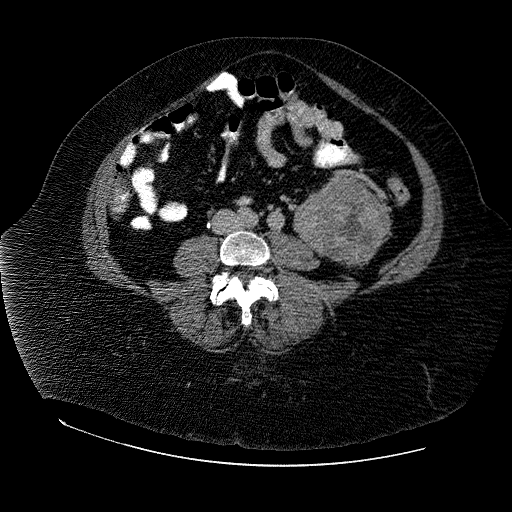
Picture 1: Contrast-enhanced CT (delayed phase), axial slice, soft-tissue window (W 400, L 90).
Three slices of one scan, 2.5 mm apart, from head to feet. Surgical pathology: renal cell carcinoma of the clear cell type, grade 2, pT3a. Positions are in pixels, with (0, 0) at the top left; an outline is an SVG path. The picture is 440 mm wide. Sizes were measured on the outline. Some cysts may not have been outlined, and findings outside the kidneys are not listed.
- Left renal mass: 85 × 79 mm, mean 70 HU; outline M335 175L353 176L364 182L387 210L391 220L387 239L373 257L360 266H347L320 256L293 229L297 207Z
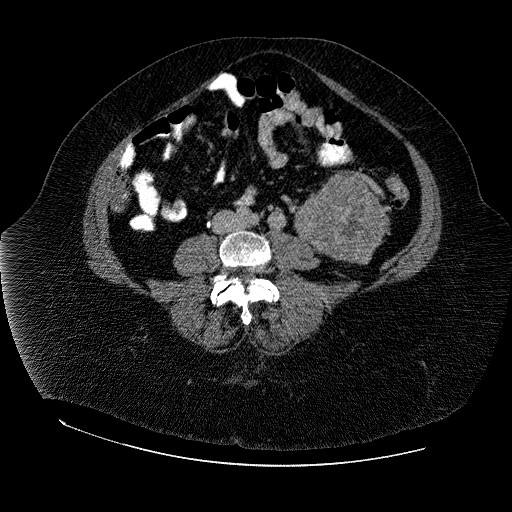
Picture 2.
- Left renal mass: 82 × 76 mm, averaging 70 HU; outline M338 173L362 177L378 198L389 221L382 242L367 263H349L319 253L300 238L294 228V216L299 207L330 176Z
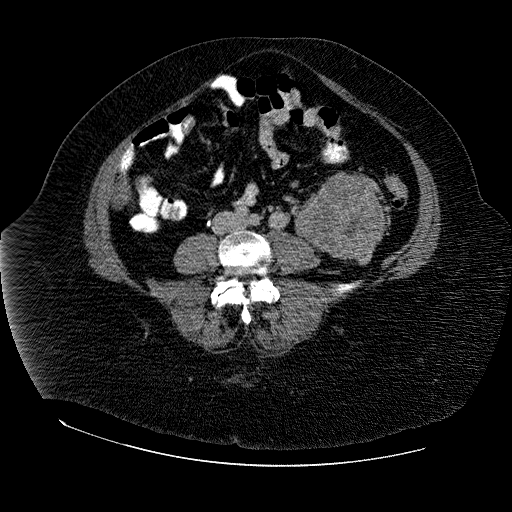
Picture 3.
- Left renal mass: 83 × 76 mm, about 75 HU; outline M339 172L365 175L385 217L386 229L365 264L353 258L333 257L296 233L295 216L327 177Z